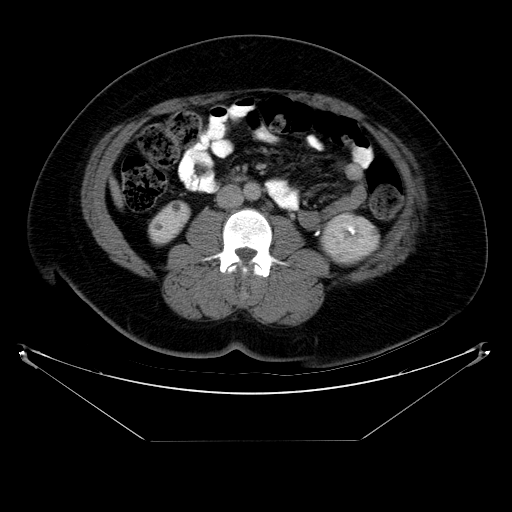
Picture 1: Contrast-enhanced CT, axial slice, soft-tissue window (W 400, L 90).
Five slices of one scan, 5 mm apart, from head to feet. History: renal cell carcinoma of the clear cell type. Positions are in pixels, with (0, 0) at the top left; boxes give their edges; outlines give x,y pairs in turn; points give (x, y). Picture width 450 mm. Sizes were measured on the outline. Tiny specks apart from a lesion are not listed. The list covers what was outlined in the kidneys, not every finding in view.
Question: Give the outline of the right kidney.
Answer: Outline (167,211,181,213,185,218,185,222,182,229,171,241,162,245,155,245,151,242,149,236,149,226,157,216), 37 mm in long axis.
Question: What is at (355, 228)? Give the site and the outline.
Answer: Left kidney, 54 × 46 mm; outline (341,213,352,213,369,220,376,228,373,234,380,236,375,251,356,264,335,263,323,253,320,244,325,225).
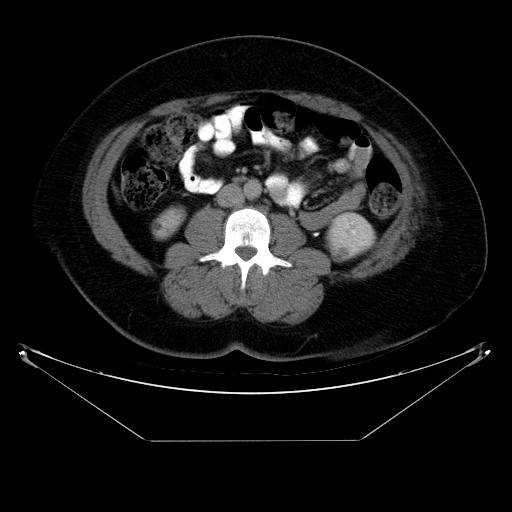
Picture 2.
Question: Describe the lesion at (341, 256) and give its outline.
Answer: Mass in the lower pole of the left kidney, 17 × 13 mm; outline (341,247,348,248,349,251,349,258,340,262,336,262,332,259,331,255,335,249).
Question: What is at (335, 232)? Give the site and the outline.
Answer: Left kidney, 46 × 41 mm; outline (349,212,361,215,375,230,376,239,373,247,353,258,350,258,347,247,337,247,330,253,326,244,325,237,329,225,341,213).
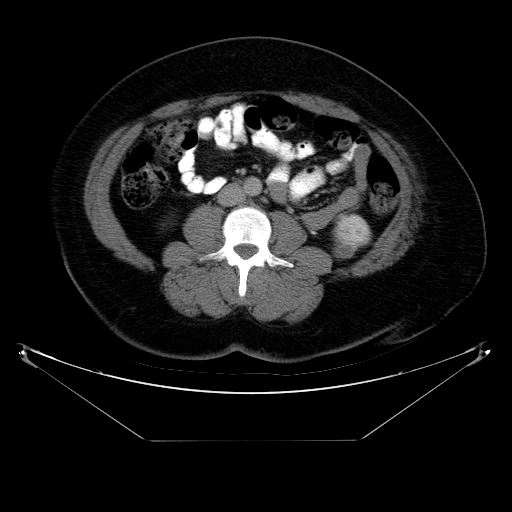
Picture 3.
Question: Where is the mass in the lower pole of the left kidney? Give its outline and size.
Answer: Outline (348,243,352,245,354,253,350,258,337,259,335,258,332,251,335,245), 20 mm in long axis.
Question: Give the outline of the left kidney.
Answer: Outline (344,213,355,213,364,219,369,225,371,232,371,239,369,244,360,247,356,251,352,245,348,242,334,244,332,238,332,231,339,215), 37 × 34 mm.
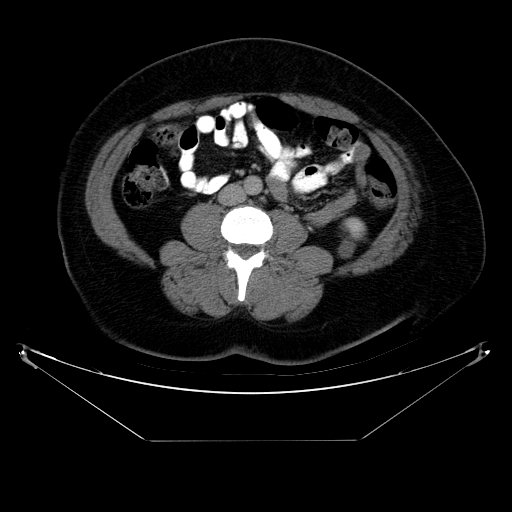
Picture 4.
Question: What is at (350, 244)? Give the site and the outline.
Answer: Mass in the lower pole of the left kidney, 18 × 14 mm; outline (347,240,353,242,355,244,355,247,351,257,347,258,342,258,338,252,338,248,341,242).
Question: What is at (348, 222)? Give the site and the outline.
Answer: Left kidney, 26 × 25 mm; outline (350,217,357,217,362,219,366,228,364,240,355,243,348,239,342,240,341,223,342,219).
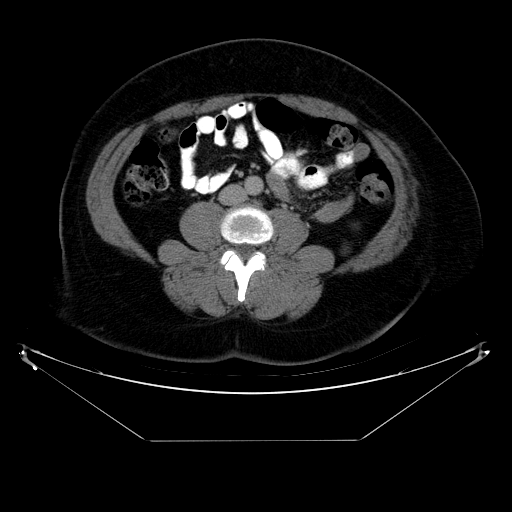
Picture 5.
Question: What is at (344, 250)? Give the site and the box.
Answer: Edge of the mass in the lower pole of the left kidney, 8 × 7 mm; box (left=341, top=246, right=349, bottom=254).